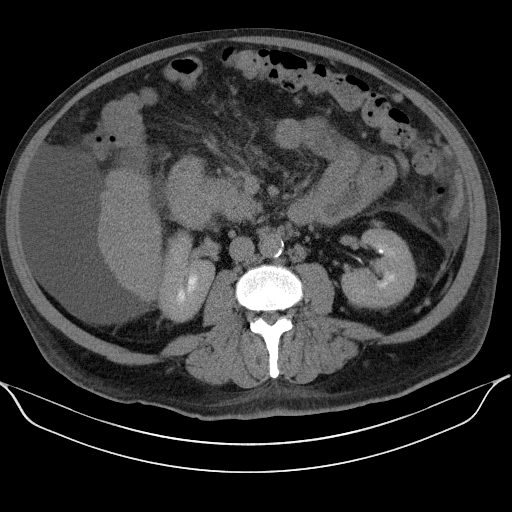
Picture 1: Axial slice of a delayed-phase CT, soft-tissue window (W 360, L 60).
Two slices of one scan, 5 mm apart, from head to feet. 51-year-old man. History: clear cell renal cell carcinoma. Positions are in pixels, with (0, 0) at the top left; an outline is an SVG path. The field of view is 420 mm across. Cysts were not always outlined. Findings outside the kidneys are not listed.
- Right kidney: 77 × 43 mm, mean 75 HU; outline M177 230H185L193 238V247L198 248L213 262L215 274L197 314L185 322L176 323L162 315L157 301L166 240Z
- Left kidney: 70 × 59 mm, averaging 65 HU; outline M372 228L391 230L405 240L416 270L415 282L410 293L399 303L380 309L359 308L348 303L340 281L343 263L356 267L361 265L349 254L360 256L366 266L367 260L378 256L374 250L361 247L355 250L351 247L364 230Z
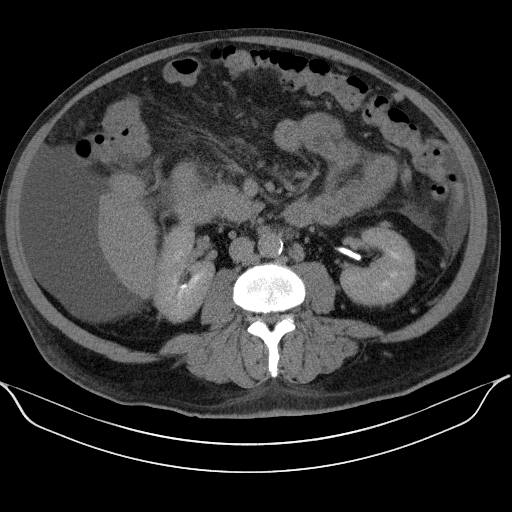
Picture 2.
- Right kidney: 84 mm in long axis, about 70 HU; outline M179 222L194 227L196 235L213 262L215 271L196 314L183 322L173 323L158 313L152 299L155 293L156 262L162 237L166 230Z
- Left kidney: 68 × 63 mm, averaging 70 HU; outline M374 226L394 230L407 240L414 253L416 272L407 293L396 301L382 306L354 303L342 289L339 280L341 262L345 261L364 267L376 255L375 250L368 256L367 252L359 249L358 251L362 258L360 261H356L344 254L351 236H358L359 230Z